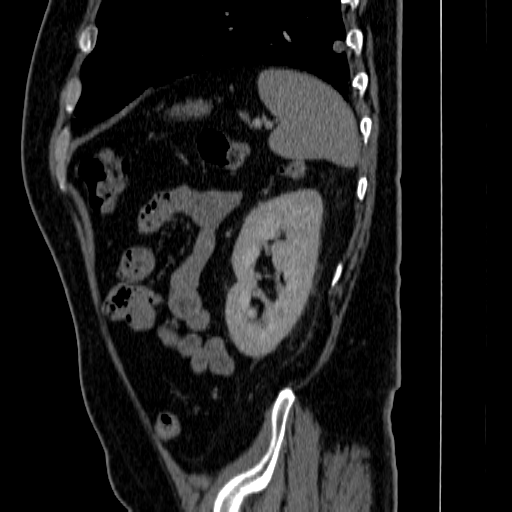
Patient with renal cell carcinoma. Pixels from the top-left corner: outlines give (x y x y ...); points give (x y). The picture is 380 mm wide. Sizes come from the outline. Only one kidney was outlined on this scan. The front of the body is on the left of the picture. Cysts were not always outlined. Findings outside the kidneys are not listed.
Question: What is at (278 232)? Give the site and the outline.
Answer: Left kidney, 13.4 cm in long axis; outline (315 189 321 197 323 211 317 266 306 304 295 326 274 349 261 357 245 355 237 349 230 338 224 313 227 291 236 280 231 257 238 234 249 213 259 202 289 191).
Sagittal reformat of a contrast-enhanced CT (venous phase), soft-tissue window.